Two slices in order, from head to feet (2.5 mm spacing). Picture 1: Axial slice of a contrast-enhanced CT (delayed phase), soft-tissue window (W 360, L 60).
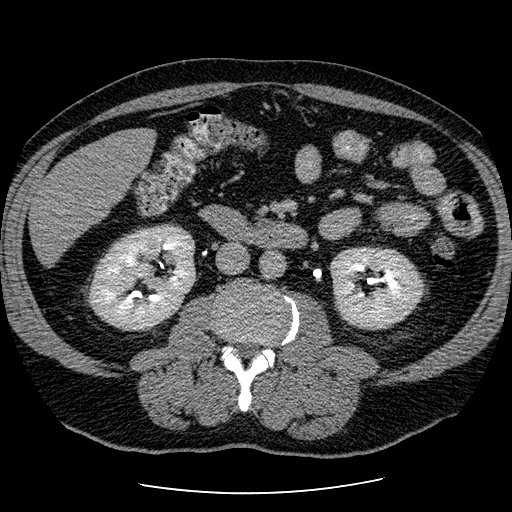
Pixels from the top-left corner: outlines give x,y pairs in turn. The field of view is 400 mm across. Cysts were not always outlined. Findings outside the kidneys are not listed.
| Finding | Details | Position |
|---|---|---|
| Right kidney | 98 × 74 mm | outline (163,224,179,226,188,231,194,240,196,278,177,312,161,323,138,331,122,330,95,315,88,302,89,288,98,260,112,242,136,229) |
| Left kidney | 77 × 66 mm | outline (357,247,380,247,401,252,416,266,424,285,420,301,404,320,388,328,363,329,346,323,335,308,329,269,338,252) |
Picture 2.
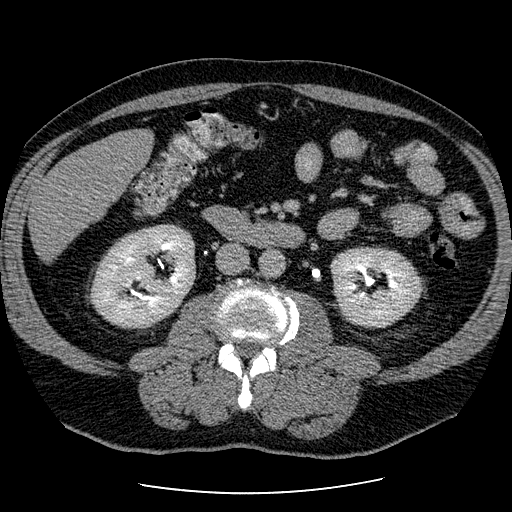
| Finding | Details | Position |
|---|---|---|
| Right kidney | 96 × 71 mm | outline (161,224,175,225,189,231,194,242,195,278,173,313,141,328,118,326,97,313,90,300,92,281,98,263,117,239,141,228) |
| Left kidney | 76 mm in long axis | outline (357,247,385,248,400,253,420,276,420,298,401,318,383,327,350,323,342,315,333,292,330,265,338,253) |